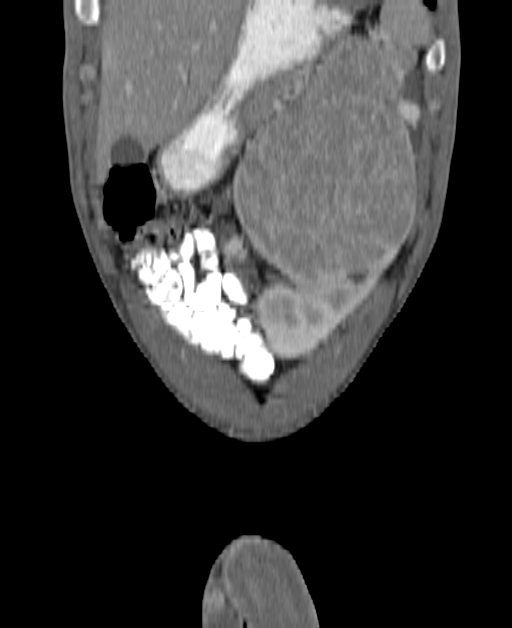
Coronal reformat of a contrast-enhanced CT, soft-tissue window.
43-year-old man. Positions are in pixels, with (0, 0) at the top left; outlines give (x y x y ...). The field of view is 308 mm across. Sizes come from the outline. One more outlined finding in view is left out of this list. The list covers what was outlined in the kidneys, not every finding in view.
- Left kidney: 77 mm in long axis; outline (293 274 306 279 322 279 330 275 336 279 349 279 357 284 364 282 371 274 375 275 373 287 367 297 317 348 299 358 275 356 269 347 255 311 257 300 264 290 275 284 288 283 289 276)